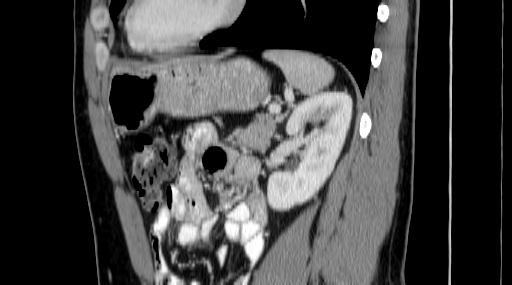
Contrast-enhanced CT, sagittal reformat, soft-tissue window (W 360, L 60).
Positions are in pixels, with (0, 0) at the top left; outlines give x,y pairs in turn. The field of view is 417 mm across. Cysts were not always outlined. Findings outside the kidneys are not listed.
- Left kidney: outline (318,92,346,92,352,99,352,115,343,146,331,173,307,201,286,210,275,210,269,204,267,197,268,178,273,172,284,172,293,167,296,161,293,154,286,152,284,145,288,136,286,124,288,116,299,101)